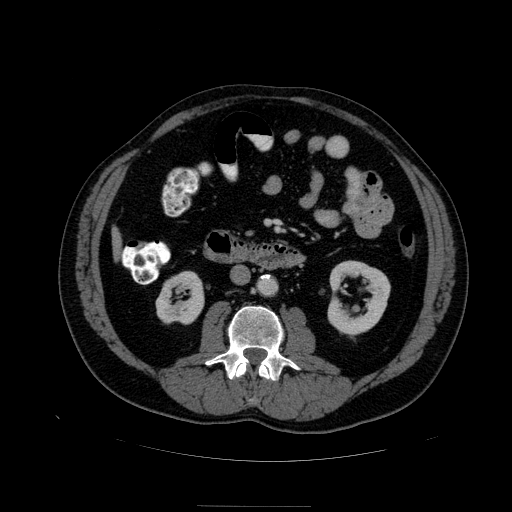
Picture 1: Contrast-enhanced CT, axial slice, soft-tissue window.
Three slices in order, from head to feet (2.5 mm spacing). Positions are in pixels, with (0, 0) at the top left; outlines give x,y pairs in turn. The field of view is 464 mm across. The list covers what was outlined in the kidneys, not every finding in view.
Right kidney: 5.5 × 4.3 cm; outline (180,272,194,272,202,283,204,305,198,317,186,324,176,321,163,323,156,314,155,303,163,282). The picture shows the left kidney, 6.9 × 5.5 cm; outline (348,260,364,262,380,270,391,287,381,318,368,331,354,335,340,333,329,323,327,316,332,294,329,284,330,272,340,262).
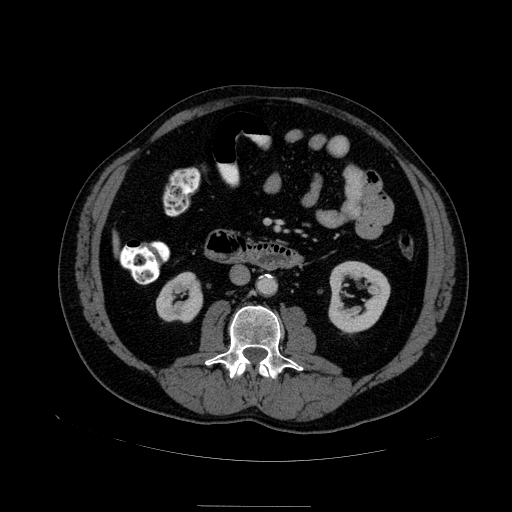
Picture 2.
The right kidney is seen (5.2 × 4.0 cm); outline (182,272,192,272,199,281,203,296,199,312,186,323,161,319,156,311,156,299,162,286). Left kidney: 6.7 × 5.8 cm; outline (347,261,366,263,386,276,390,286,389,297,379,318,371,327,357,333,344,333,329,321,328,315,331,296,329,276,334,267).
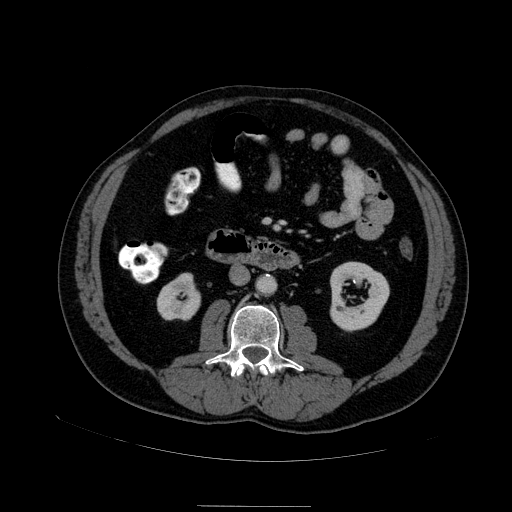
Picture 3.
The picture shows the right kidney, 4.8 × 3.9 cm; outline (190,273,193,276,196,288,199,291,199,308,190,319,187,320,164,319,158,312,156,306,156,299,161,288,180,274). Left kidney: 6.5 × 5.6 cm; outline (344,262,362,262,385,276,389,286,389,294,374,323,366,328,347,331,334,323,330,317,329,280,334,267).